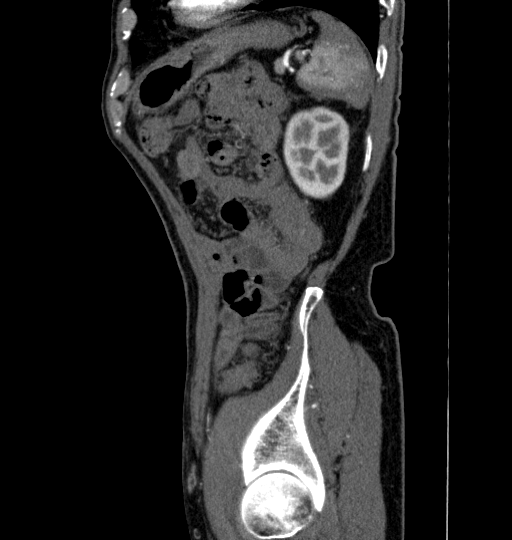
Sagittal reformat of a contrast-enhanced CT (arterial phase), soft-tissue window.
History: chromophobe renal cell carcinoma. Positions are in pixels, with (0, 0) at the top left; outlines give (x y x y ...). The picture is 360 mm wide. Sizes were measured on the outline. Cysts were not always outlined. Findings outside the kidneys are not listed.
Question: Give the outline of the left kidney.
Answer: Outline (320 107 338 113 345 120 349 138 345 172 340 184 332 194 317 197 303 193 293 181 285 160 284 141 287 125 292 116 301 111), 6.4 × 4.6 cm.